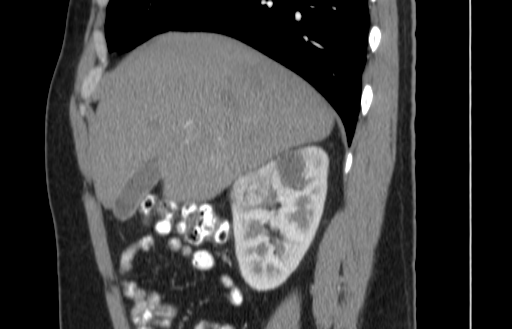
Sagittal reformat of a contrast-enhanced CT (arterial phase), soft-tissue window (W 400, L 40).
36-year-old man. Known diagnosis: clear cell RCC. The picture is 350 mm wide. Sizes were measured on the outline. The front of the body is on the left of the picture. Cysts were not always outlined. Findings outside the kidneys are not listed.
Right renal mass: 30 × 26 mm, about 95 HU. Right kidney: 109 mm in long axis.